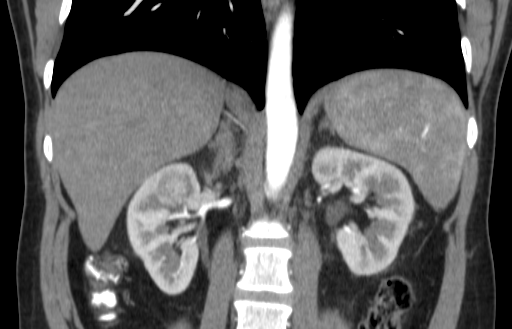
Coronal reformat of an arterial-phase CT, soft-tissue window (W 400, L 40).
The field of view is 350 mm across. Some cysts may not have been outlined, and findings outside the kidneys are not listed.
The right kidney is seen. Right renal mass: 2.8 cm in long axis, averaging 90 HU. The left kidney is seen.
Tissue diagnosis of the right renal mass: renal cell carcinoma of the clear cell type.